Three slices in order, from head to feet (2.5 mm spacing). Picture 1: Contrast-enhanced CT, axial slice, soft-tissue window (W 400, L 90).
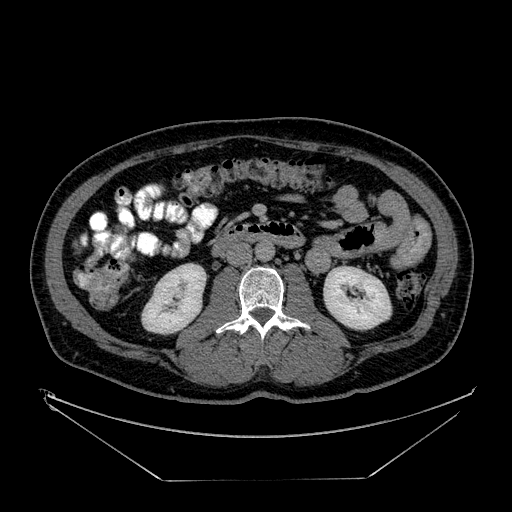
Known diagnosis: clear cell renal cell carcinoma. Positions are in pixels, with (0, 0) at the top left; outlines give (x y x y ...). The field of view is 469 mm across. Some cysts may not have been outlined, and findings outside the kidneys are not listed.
Right kidney: 7.8 × 4.8 cm, about 170 HU; outline (193 263 201 265 206 278 201 310 195 318 177 332 161 334 147 331 143 327 141 314 156 283 179 265). Left kidney: 7.1 × 5.4 cm; outline (346 265 362 269 379 278 390 298 392 312 390 318 365 330 355 330 337 321 324 303 323 289 328 271).
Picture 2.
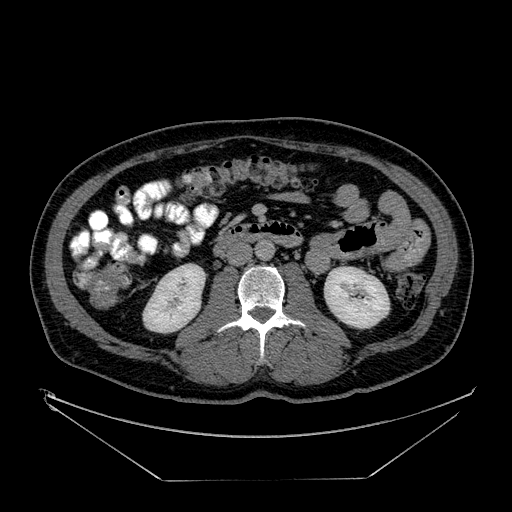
Right kidney: 7.7 × 4.7 cm, mean 170 HU; outline (191 263 200 265 205 272 205 283 201 294 201 308 196 316 173 332 153 332 144 327 144 307 161 277 179 265). The left kidney is seen (6.8 × 5.2 cm, mean 175 HU); outline (339 266 353 266 377 277 385 287 389 297 390 313 377 325 363 329 350 327 338 321 328 309 324 299 324 283 328 272).
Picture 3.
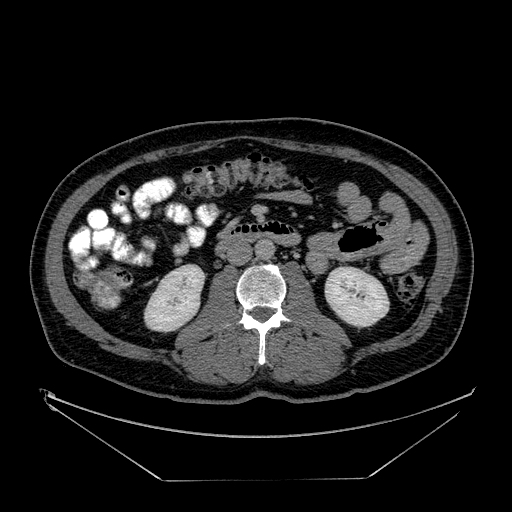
The picture shows the right kidney, 7.3 cm in long axis, about 170 HU; outline (181 265 198 265 205 277 196 314 173 331 161 332 147 327 143 318 144 310 161 278). The left kidney is seen (6.6 cm in long axis, mean 175 HU); outline (351 266 362 269 377 278 384 287 389 302 386 316 367 327 356 327 338 318 324 294 328 274 333 269).